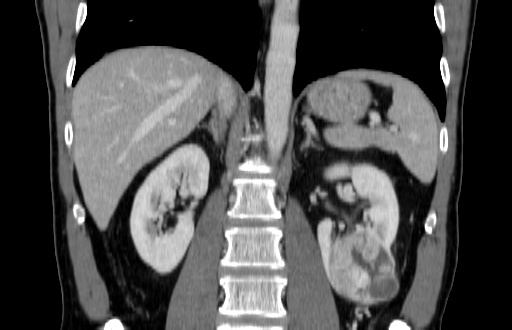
Coronal reformat of a contrast-enhanced CT, soft-tissue window (W 400, L 90).
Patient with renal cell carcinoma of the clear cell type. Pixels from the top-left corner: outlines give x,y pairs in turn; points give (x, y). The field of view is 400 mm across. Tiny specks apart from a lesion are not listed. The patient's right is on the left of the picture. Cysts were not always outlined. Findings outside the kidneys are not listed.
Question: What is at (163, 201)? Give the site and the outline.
Answer: Right kidney, 107 × 52 mm; outline (183,144,197,144,203,148,209,163,207,188,203,197,192,199,194,229,182,258,176,268,161,275,140,259,134,246,130,229,134,195,148,173,172,151).
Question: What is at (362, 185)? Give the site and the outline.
Answer: Left kidney; outline (335,163,369,163,389,177,396,193,399,212,396,236,389,249,379,242,370,227,349,230,334,244,324,264,317,239,319,222,324,218,337,221,340,212,349,215,357,207,341,200,336,190,339,183,343,185,350,180,338,178,329,181,324,174,326,167).
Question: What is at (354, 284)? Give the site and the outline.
Answer: Mass in the left kidney, 63 mm in long axis; outline (370,228,379,242,393,254,398,286,391,300,357,303,341,297,331,287,325,263,334,244,349,231).